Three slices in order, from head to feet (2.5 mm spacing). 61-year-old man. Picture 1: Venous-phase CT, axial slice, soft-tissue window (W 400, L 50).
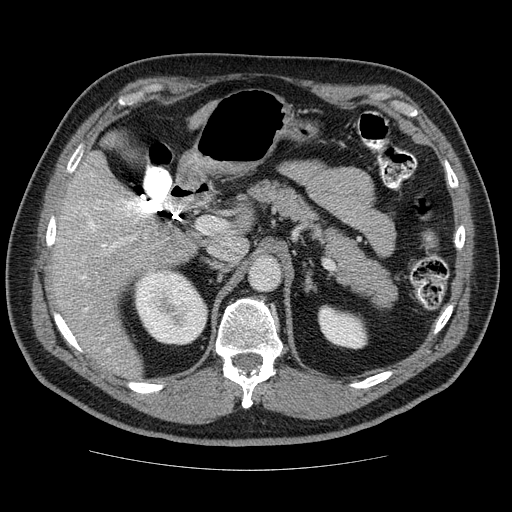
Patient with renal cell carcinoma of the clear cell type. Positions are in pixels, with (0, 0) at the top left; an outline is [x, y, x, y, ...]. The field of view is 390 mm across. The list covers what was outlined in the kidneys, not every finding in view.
FINDINGS:
1. The right kidney is seen (6.3 cm in long axis, mean 160 HU); outline [152, 271, 178, 272, 192, 283, 207, 307, 206, 322, 201, 333, 190, 343, 181, 345, 162, 343, 144, 327, 135, 308, 134, 289, 136, 281].
2. Left kidney: 4.5 cm in long axis, averaging 160 HU; outline [328, 305, 360, 317, 367, 336, 366, 345, 354, 349, 329, 342, 322, 334, 318, 322, 320, 306].
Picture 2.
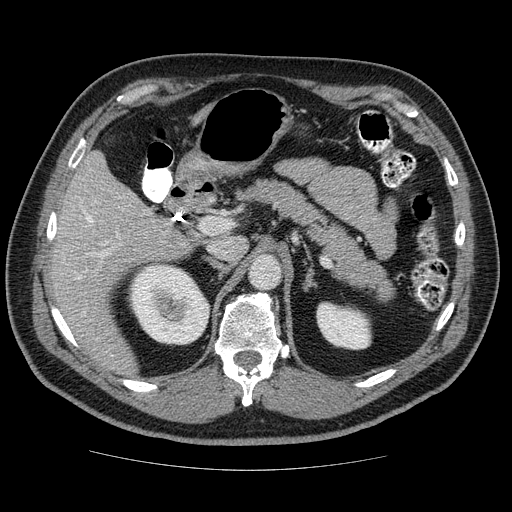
FINDINGS:
1. The right kidney is seen (6.8 × 5.4 cm); outline [167, 265, 180, 268, 202, 291, 209, 304, 206, 326, 198, 339, 184, 345, 165, 344, 151, 338, 142, 329, 130, 307, 128, 296, 133, 278, 146, 267].
2. Left kidney: 5.0 cm in long axis, mean 165 HU; outline [325, 301, 350, 306, 364, 313, 370, 325, 370, 345, 355, 350, 329, 343, 317, 324, 318, 305].
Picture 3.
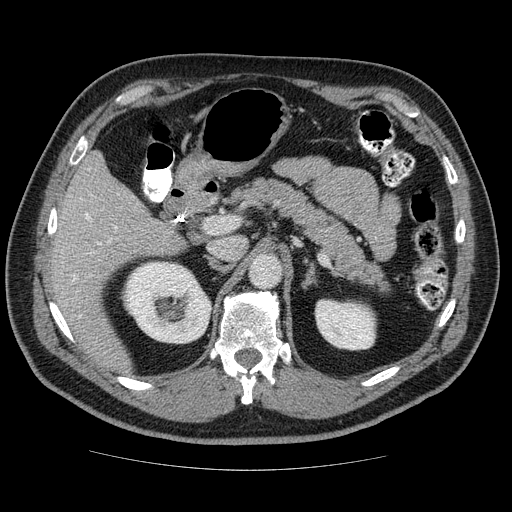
FINDINGS:
1. The picture shows the right kidney, 7.3 × 5.9 cm; outline [166, 261, 178, 263, 191, 271, 211, 303, 209, 321, 201, 337, 184, 344, 165, 343, 149, 337, 124, 309, 121, 297, 124, 283, 135, 267, 146, 262].
2. Left kidney: 5.5 × 4.2 cm, mean 165 HU; outline [322, 298, 340, 301, 352, 299, 369, 304, 376, 317, 376, 336, 373, 346, 367, 349, 349, 350, 329, 344, 316, 325, 314, 310, 316, 302].